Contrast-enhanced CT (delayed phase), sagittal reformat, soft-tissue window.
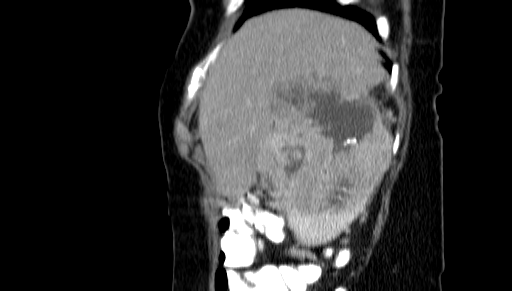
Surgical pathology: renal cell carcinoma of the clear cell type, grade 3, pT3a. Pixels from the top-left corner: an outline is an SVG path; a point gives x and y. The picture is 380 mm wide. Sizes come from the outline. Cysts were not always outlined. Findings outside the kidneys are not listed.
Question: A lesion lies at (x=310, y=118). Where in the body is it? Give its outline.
Answer: Tumor in the right kidney, 108 mm in long axis; outline M331 83L339 87L349 96L368 101L376 109L383 125L391 135L390 165L376 187H366L365 189L362 187L360 189L343 188L333 196L323 211L310 215H301L297 213L286 215L268 205L266 202L267 196L261 187L260 172L256 158L262 141L270 132L275 124L284 95L289 89L296 85Z.
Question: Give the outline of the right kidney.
Answer: Outline M343 188H374L365 210L330 241L309 248L297 244L292 233L291 224L286 217L287 214H318Z.